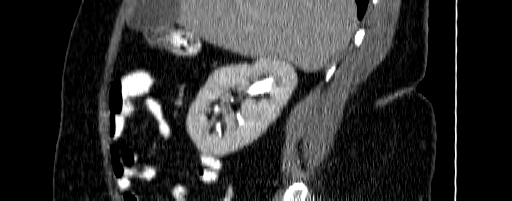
Contrast-enhanced CT (delayed phase), sagittal reformat, soft-tissue window.
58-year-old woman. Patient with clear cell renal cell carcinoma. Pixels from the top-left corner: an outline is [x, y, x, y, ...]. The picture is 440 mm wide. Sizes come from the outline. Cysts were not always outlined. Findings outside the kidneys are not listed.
[{"finding": "right kidney", "details": "109 mm in long axis", "outline": "[269, 56, 287, 61, 294, 67, 296, 86, 274, 121, 257, 139, 223, 156, 196, 147, 188, 133, 186, 120, 190, 105, 211, 73, 225, 64, 245, 61, 249, 64, 257, 58]"}]